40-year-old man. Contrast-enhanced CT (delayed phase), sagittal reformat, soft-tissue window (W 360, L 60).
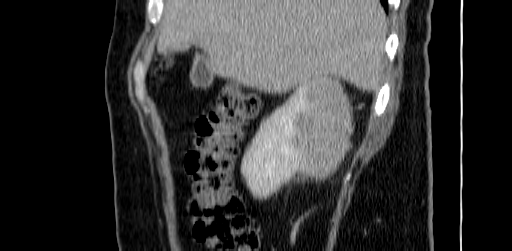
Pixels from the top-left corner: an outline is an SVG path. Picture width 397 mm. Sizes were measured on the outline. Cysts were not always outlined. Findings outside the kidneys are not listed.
- Right kidney: mean 130 HU; outline M310 81L305 105L292 115L290 127L284 138L293 154L298 172L274 195L265 199L254 198L240 173L244 151L262 119L301 84Z
- Region outlined for the tumor in the right kidney: outline M317 77H334L342 83L350 101L353 127L349 139L352 146L332 176L324 179H312L299 172L285 138L292 116L305 105L311 81Z
Pathology of the tumor in the right kidney: clear cell RCC.